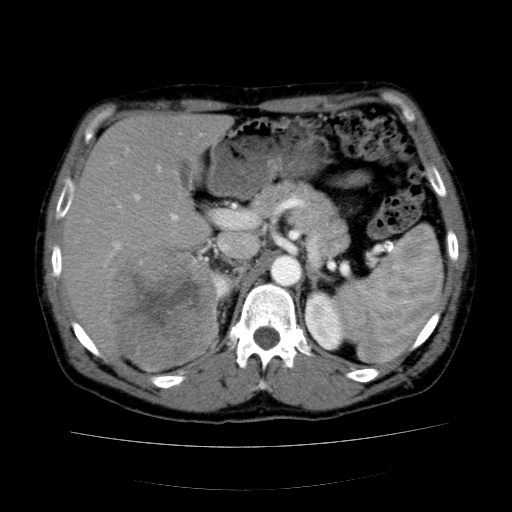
Picture 1: Contrast-enhanced CT, axial slice, soft-tissue window (W 300, L 70).
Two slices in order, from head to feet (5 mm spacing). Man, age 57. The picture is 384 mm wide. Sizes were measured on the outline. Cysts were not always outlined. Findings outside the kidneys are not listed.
- Right renal mass: 9.9 × 9.2 cm, about 65 HU
- Right kidney: about 125 HU
- Left kidney: 4.8 cm in long axis, mean 150 HU
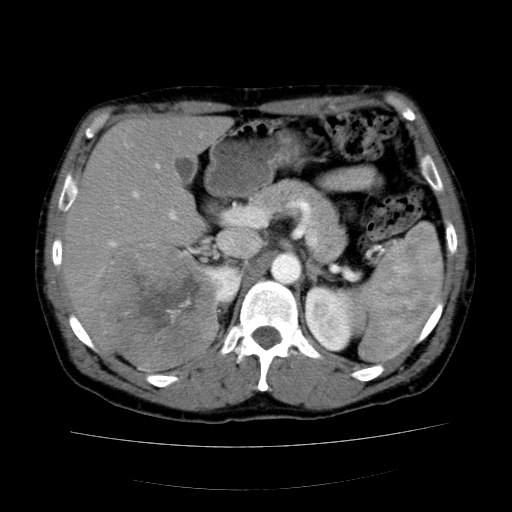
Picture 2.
- Right renal mass: 10.2 cm in long axis, about 65 HU
- Right kidney: 3.4 cm in long axis, about 155 HU
- Left kidney: 5.2 × 3.5 cm, mean 150 HU
Pathology of the right renal mass: chromophobe renal cell carcinoma.